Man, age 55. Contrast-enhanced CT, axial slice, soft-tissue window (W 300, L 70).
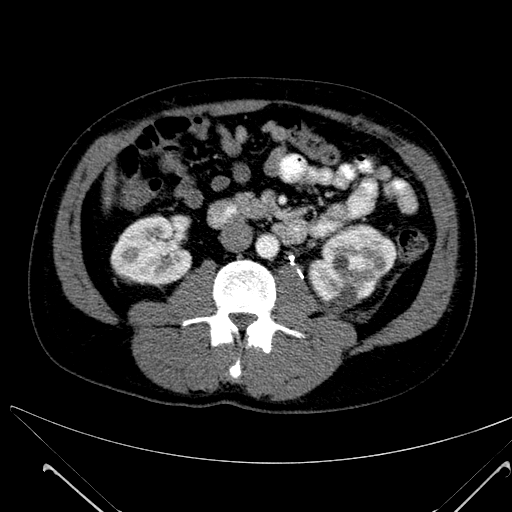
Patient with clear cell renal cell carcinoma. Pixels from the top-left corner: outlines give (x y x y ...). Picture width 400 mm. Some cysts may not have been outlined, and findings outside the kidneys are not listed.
- Right kidney: 74 × 57 mm; outline (179 214 190 218 187 239 182 246 190 253 191 264 180 279 157 286 126 281 115 275 110 264 110 254 121 233 133 222 155 215 168 218)
- Left renal cyst (no. 1): 15 × 15 mm, averaging 15 HU; outline (336 254 343 254 348 257 348 266 346 269 337 271 333 268 332 261)
- Left renal cyst (no. 2): 24 × 15 mm, about 20 HU; outline (344 287 353 287 357 293 358 301 340 312 332 310 329 305 329 300 338 296)
- Left kidney: 73 mm in long axis; outline (365 225 392 240 396 250 394 263 368 297 358 301 358 293 349 285 343 287 337 296 325 301 313 290 308 278 309 264 321 258 325 241 336 233 350 226)